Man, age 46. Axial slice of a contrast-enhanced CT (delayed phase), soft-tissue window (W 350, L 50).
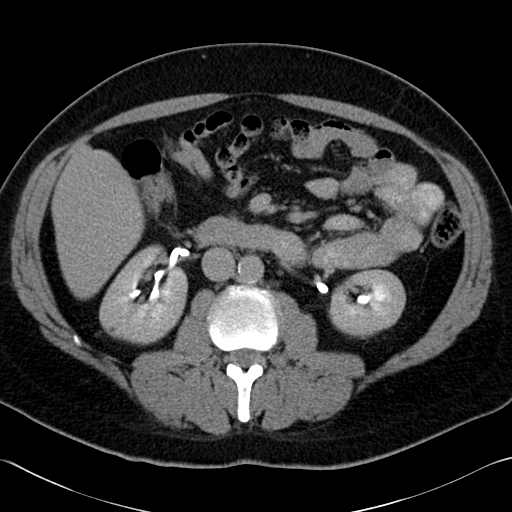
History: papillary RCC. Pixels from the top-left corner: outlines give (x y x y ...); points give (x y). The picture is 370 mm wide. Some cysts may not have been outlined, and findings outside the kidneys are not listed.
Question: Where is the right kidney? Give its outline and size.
Answer: Outline (159 245 187 277 186 302 181 316 166 335 153 343 141 345 114 337 104 329 99 318 103 298 116 274 135 253 147 246), 7.5 × 5.7 cm.
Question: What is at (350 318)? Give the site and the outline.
Answer: Left kidney, 5.9 × 4.6 cm; outline (378 269 390 272 400 280 405 292 405 303 400 318 389 327 360 337 338 330 331 323 328 312 331 294 334 287 348 276 360 271).